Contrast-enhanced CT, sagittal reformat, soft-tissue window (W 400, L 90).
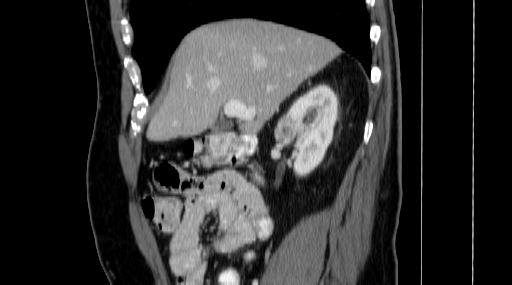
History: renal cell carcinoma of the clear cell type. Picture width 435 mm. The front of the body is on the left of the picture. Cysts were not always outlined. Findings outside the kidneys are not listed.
FINDINGS:
1. Edge of the tumor in the right kidney: 23 mm in long axis.
2. The picture shows the right kidney.